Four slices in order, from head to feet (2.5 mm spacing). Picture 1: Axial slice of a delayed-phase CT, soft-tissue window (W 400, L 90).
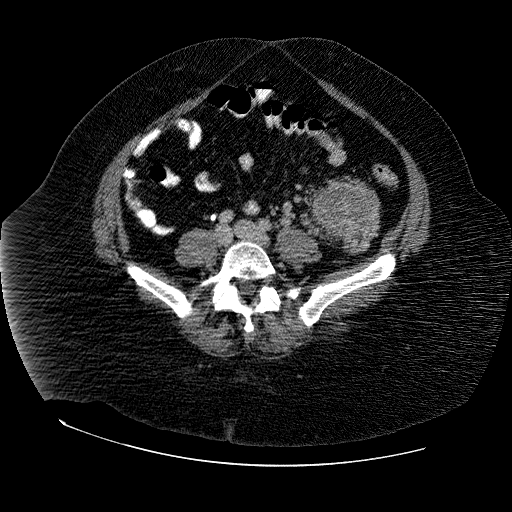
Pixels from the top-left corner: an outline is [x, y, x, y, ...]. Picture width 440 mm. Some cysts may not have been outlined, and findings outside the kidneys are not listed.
- Tumor in the left kidney: 6.2 × 5.5 cm; outline [332, 180, 365, 182, 374, 190, 380, 203, 379, 228, 369, 239, 347, 240, 328, 236, 312, 212, 313, 200, 319, 189, 325, 187]
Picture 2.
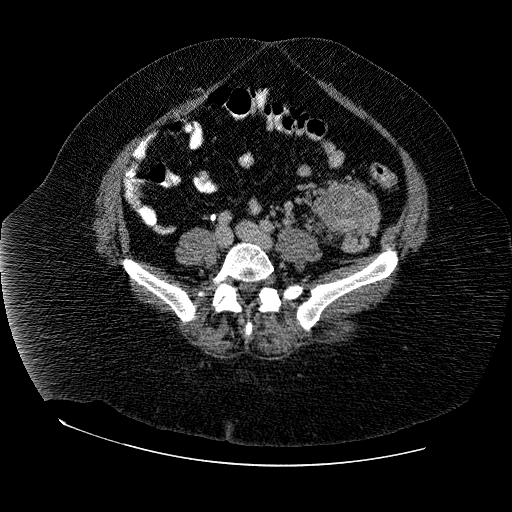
- Tumor in the left kidney: 6.0 × 4.9 cm; outline [333, 181, 363, 183, 367, 191, 373, 192, 380, 212, 378, 229, 370, 235, 357, 238, 328, 231, 313, 209, 314, 201, 321, 189]
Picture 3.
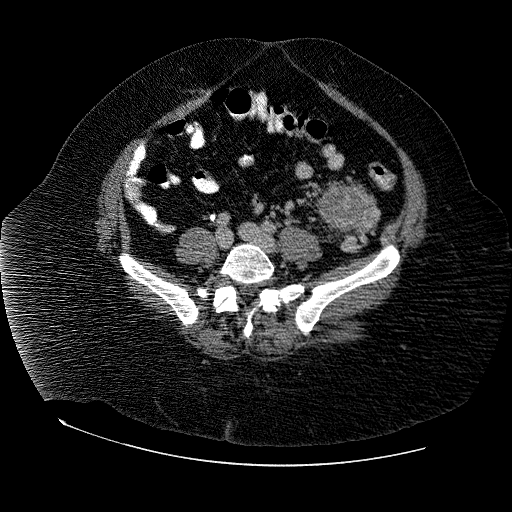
- Edge of the tumor in the left kidney: 5.7 × 4.2 cm; outline [333, 182, 348, 186, 358, 183, 367, 193, 373, 196, 380, 214, 375, 227, 367, 232, 361, 233, 352, 229, 344, 232, 329, 229, 319, 214, 316, 203]
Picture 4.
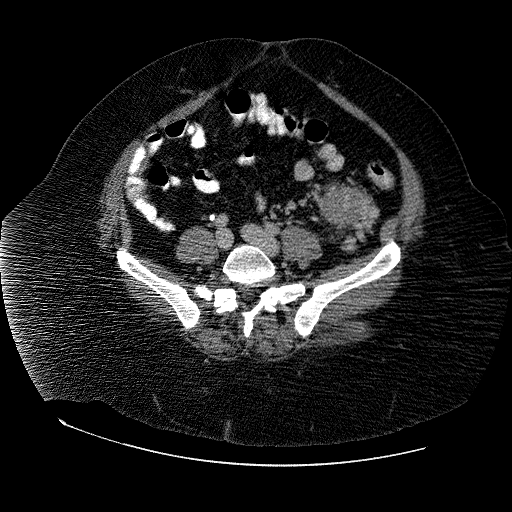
- Edge of the tumor in the left kidney: 5.4 cm in long axis; outline [333, 184, 342, 184, 365, 189, 372, 197, 378, 211, 370, 229, 361, 231, 347, 226, 338, 229, 335, 225, 326, 221, 320, 213, 318, 201, 324, 195, 326, 187]
Tissue diagnosis of the tumor in the left kidney: renal cell carcinoma of the clear cell type.